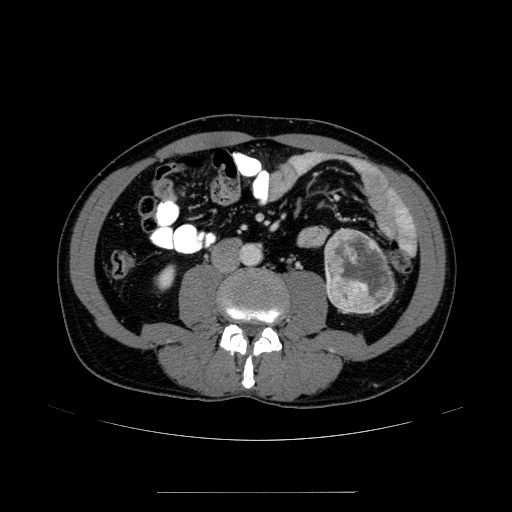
Picture 1: Contrast-enhanced CT, axial slice, soft-tissue window (W 400, L 90).
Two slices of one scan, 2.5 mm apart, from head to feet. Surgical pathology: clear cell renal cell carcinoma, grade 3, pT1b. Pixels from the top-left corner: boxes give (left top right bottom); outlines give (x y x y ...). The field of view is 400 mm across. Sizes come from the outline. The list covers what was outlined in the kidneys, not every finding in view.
- Right kidney: 2.3 × 1.4 cm, averaging 140 HU; outline (172 264 175 266 176 271 170 287 161 291 157 287 157 275 166 265)
- Left renal mass: 7.1 cm in long axis, mean 100 HU; outline (340 228 356 229 373 238 384 252 393 273 396 290 393 298 372 313 341 312 328 299 325 244)
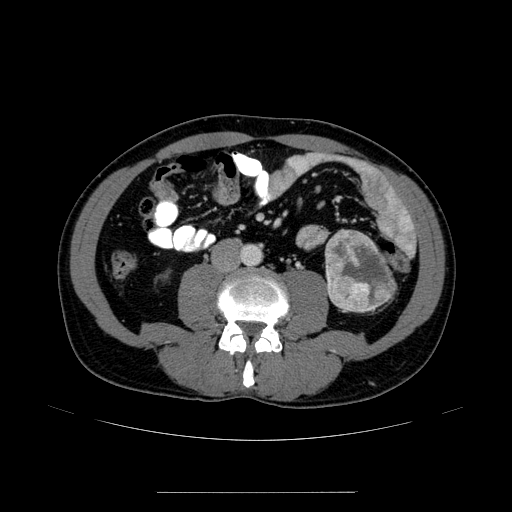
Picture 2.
- Right kidney: 0.9 cm in long axis; box (161 271 170 281)
- Left renal mass: 6.9 cm in long axis, mean 105 HU; outline (339 229 354 229 370 237 384 254 396 282 393 299 371 311 343 312 328 297 325 246)